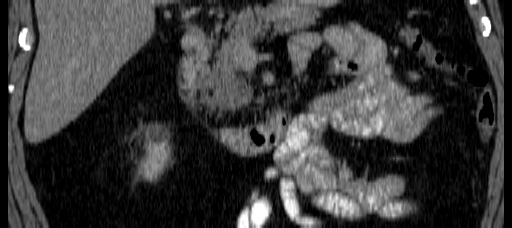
Coronal reformat of a contrast-enhanced CT (delayed phase), soft-tissue window.
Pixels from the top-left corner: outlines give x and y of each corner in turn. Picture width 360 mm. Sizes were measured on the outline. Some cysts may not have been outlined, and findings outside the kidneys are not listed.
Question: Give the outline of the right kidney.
Answer: <outline>146 125 149 126 146 130 149 141 159 146 168 139 171 146 171 159 155 181 145 181 136 172 136 161 143 151 139 140</outline>.
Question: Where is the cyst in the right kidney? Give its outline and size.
Answer: <outline>151 125 164 125 169 132 169 137 165 141 161 143 160 145 156 145 154 143 149 141 147 137 147 129</outline>, 1.7 cm in long axis.